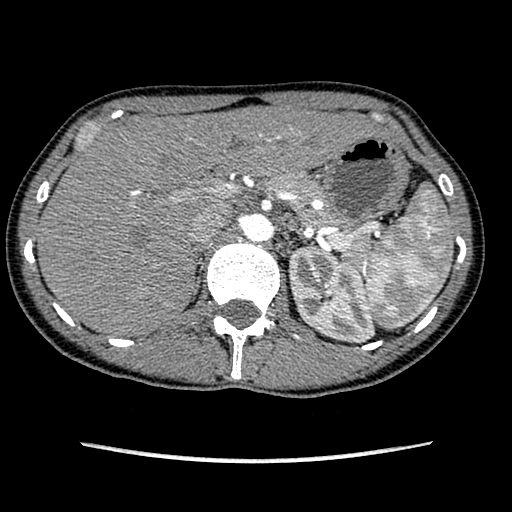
Picture 1: Axial slice of a contrast-enhanced CT (arterial phase), soft-tissue window (W 350, L 50).
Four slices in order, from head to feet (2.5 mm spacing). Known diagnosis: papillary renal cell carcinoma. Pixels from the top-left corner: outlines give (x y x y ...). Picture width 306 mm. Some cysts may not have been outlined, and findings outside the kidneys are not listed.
- Left kidney: 69 × 45 mm; outline (301 247 317 247 331 253 340 261 357 268 362 278 365 305 374 327 373 336 359 343 340 340 320 333 301 319 291 288 289 266 292 253)
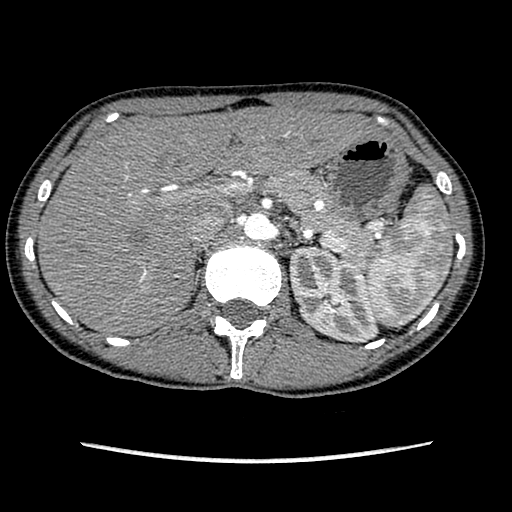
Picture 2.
- Left kidney: 70 × 45 mm; outline (318 247 339 260 359 266 364 278 370 314 377 326 377 333 372 338 363 341 335 339 321 333 302 318 290 276 290 258 297 248)
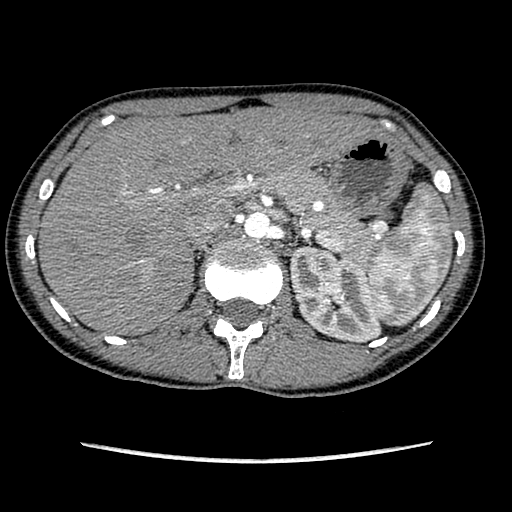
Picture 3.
- Left kidney: 71 × 46 mm; outline (297 248 319 248 328 251 337 260 346 258 363 267 370 308 379 324 378 335 365 341 338 339 321 333 304 319 291 280 291 258)
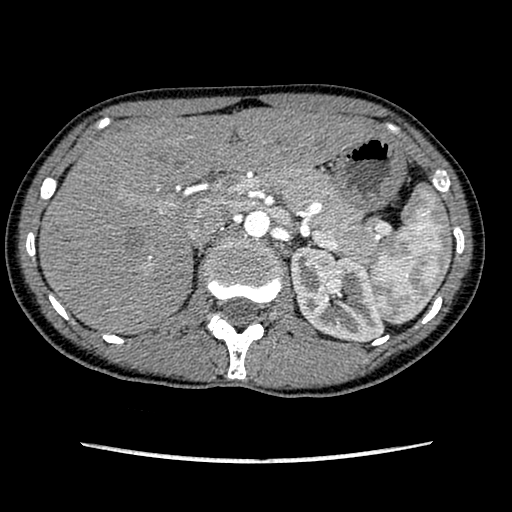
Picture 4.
- Left kidney: 71 mm in long axis; outline (309 247 328 252 335 260 350 258 360 263 367 271 374 308 383 324 383 331 372 339 357 341 326 334 312 325 297 303 291 273 291 258 299 248)